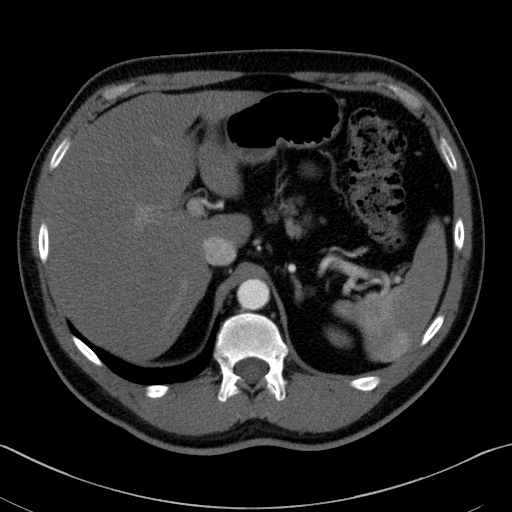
Picture 1: Contrast-enhanced CT, axial slice, soft-tissue window (W 450, L 110).
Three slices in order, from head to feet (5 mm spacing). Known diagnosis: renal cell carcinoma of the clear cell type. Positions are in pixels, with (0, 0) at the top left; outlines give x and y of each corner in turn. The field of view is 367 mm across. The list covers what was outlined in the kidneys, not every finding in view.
FINDINGS: Left kidney: 20 × 11 mm, averaging 25 HU; <outline>331 327 338 329 346 333 351 339 351 342 346 346 335 345 327 338 326 330</outline>.
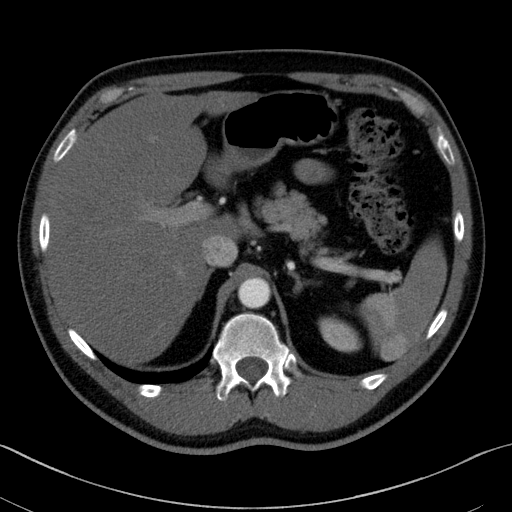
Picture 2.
FINDINGS: The left kidney is seen (37 mm in long axis, averaging 110 HU); <outline>334 315 351 324 358 331 362 341 361 348 355 352 348 353 338 351 322 339 317 323 318 318 322 316</outline>.
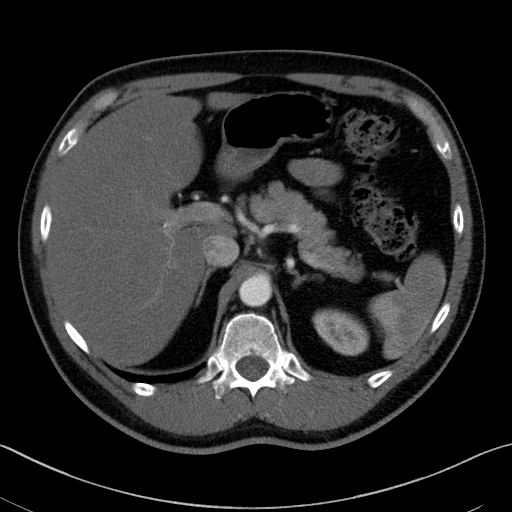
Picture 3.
FINDINGS: Left kidney: 45 × 28 mm, averaging 110 HU; <outline>321 309 335 309 351 314 364 325 368 335 367 346 364 351 356 355 345 355 335 351 319 337 315 329 312 318 315 311</outline>.